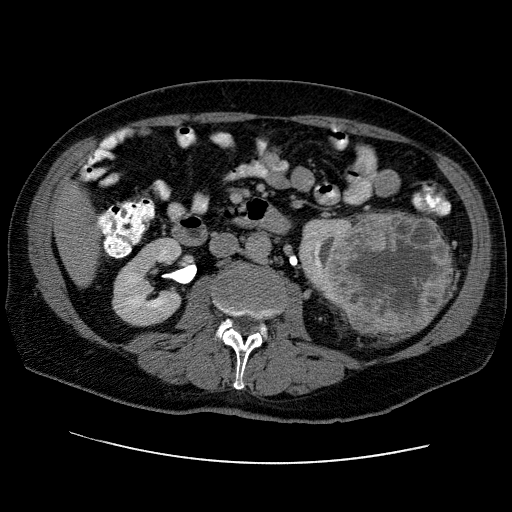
Picture 1: Axial slice of a contrast-enhanced CT (delayed phase), soft-tissue window (W 450, L 110).
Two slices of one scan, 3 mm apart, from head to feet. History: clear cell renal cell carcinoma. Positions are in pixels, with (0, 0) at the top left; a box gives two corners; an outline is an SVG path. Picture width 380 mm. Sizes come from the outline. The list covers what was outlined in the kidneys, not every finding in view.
FINDINGS:
1. The picture shows the right kidney (part 1 of 2), 71 × 51 mm, about 165 HU; outline M164 237L174 239L180 247V255L171 264H157L154 269L157 272L148 274L153 287L148 296L156 298L161 291L173 287L180 298L178 308L164 320L151 324L137 325L125 321L112 305L113 287L118 272L154 240Z.
2. The right kidney (part 2 of 2) is seen (10 × 6 mm); box x1=162 y1=272 x2=174 y2=279.
3. The picture shows the left kidney, about 145 HU; outline M318 218H343L351 225L334 239L324 262L328 300L305 276L298 256L303 227L307 221Z.
4. A left renal mass is seen (102 × 94 mm, averaging 70 HU); outline M397 210L434 219L450 247L453 278L446 292L445 303L426 326L404 338L387 333H360L352 328L345 313L329 301L325 262L329 248L335 238L364 213Z.
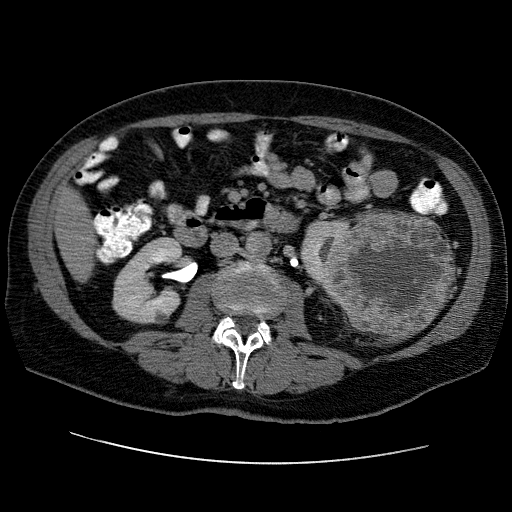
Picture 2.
FINDINGS:
1. The right kidney (part 1 of 2) is seen (70 × 50 mm, averaging 160 HU); outline M161 237L175 239L181 249L179 264L176 267L159 263L149 269L152 274L148 280L157 294L166 286H173L179 296L177 306L169 316L156 311L154 322H136L119 315L113 308L114 282L119 271L140 248Z.
2. The picture shows the right kidney (part 2 of 2), 11 mm in long axis; outline M174 271L173 279L163 278L161 276L166 272Z.
3. The left kidney is seen (about 140 HU); outline M317 220H342L347 221L349 227L333 239L323 259L327 294L307 275L300 258V250L306 228L311 222Z.
4. The picture shows a left renal mass, 100 × 97 mm, averaging 65 HU; outline M367 211H401L434 220L439 225L442 236L448 240L453 255L455 279L444 306L425 327L397 342L388 335L354 329L345 312L328 294L324 260L328 247L335 237L355 224L358 215Z.